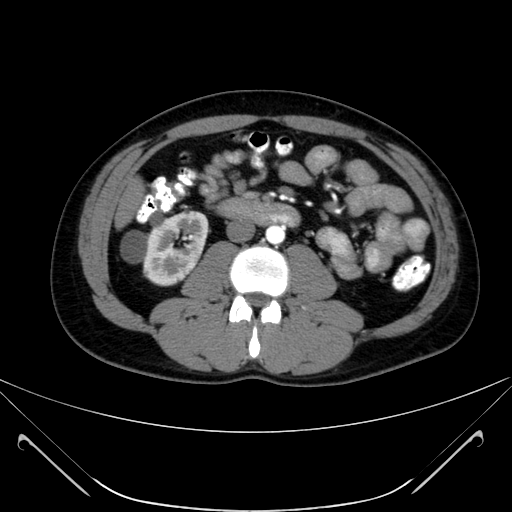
Picture 1: Axial slice of a contrast-enhanced CT (arterial phase), soft-tissue window (W 350, L 50), mean of 3 thin slices.
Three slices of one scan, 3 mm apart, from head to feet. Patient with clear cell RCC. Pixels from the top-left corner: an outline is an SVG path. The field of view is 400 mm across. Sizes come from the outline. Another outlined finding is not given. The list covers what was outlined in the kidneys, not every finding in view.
- Right renal cyst: 26 mm in long axis; outline M132 230H136L147 235V250L142 261L133 263L125 260L122 256L120 250L121 242L126 233Z
- Right kidney: 67 × 45 mm; outline M182 211L202 212L207 220L208 229L203 251L189 274L170 285H158L145 277L142 261L148 250L147 233L152 227L161 225L164 218Z
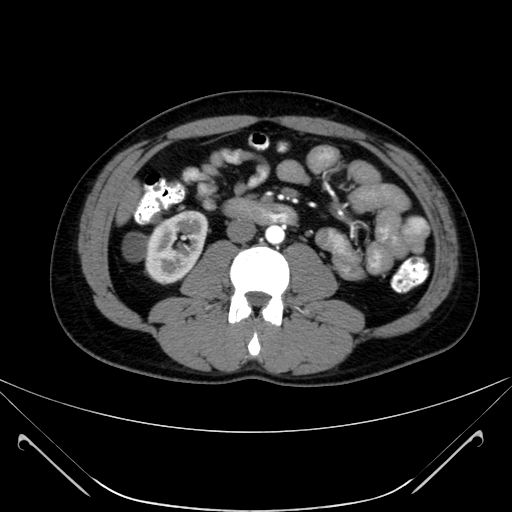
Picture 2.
- Right renal cyst: 24 mm in long axis; outline M130 232L141 233L147 236L148 240L145 256L138 261L128 260L124 255L122 249L125 237Z
- Right kidney: 65 × 43 mm; outline M185 210L202 213L207 222L204 245L190 271L169 283L157 282L147 275L144 258L148 250L147 236L163 220Z
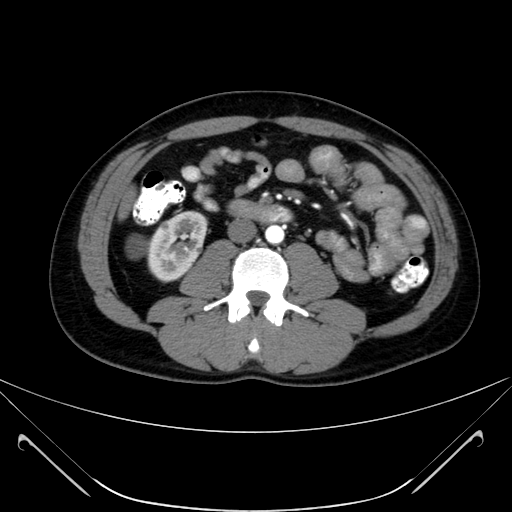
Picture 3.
- Right renal cyst: 20 mm in long axis; outline M133 234H138L142 236L148 242V248L147 253L137 258H131L128 256L126 250L127 241L129 236Z
- Right kidney: 62 × 40 mm; outline M183 211L201 213L207 223L203 246L196 250L200 254L177 279L163 281L150 271L147 262L148 239L161 222Z